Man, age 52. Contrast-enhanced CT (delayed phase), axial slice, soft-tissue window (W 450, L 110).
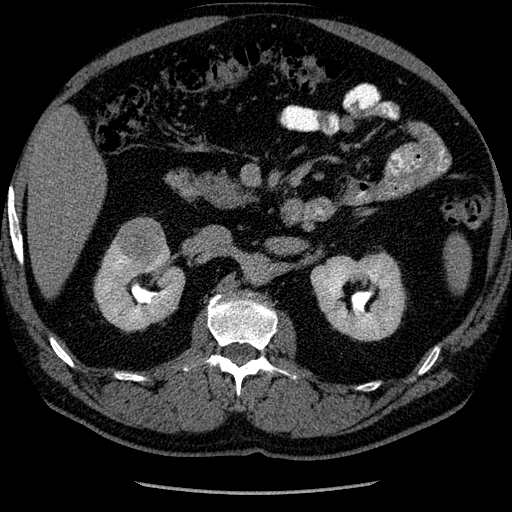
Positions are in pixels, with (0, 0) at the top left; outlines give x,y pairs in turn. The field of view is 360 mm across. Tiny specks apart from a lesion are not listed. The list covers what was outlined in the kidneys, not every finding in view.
FINDINGS:
1. The right kidney is seen (6.8 cm in long axis); outline (114,238,119,254,134,271,143,272,159,266,166,258,168,247,171,254,175,257,175,265,185,274,185,285,177,308,162,321,151,324,141,331,126,332,119,330,102,316,94,298,94,277,104,253).
2. Tumor in the right kidney: 4.0 × 3.7 cm, mean 105 HU; outline (140,216,146,216,159,222,167,247,166,259,155,268,136,271,119,254,115,242,119,226).
3. Left kidney: 7.4 × 6.5 cm; outline (385,252,397,261,406,298,401,321,394,333,379,340,353,339,334,329,318,305,310,282,310,273,312,269,333,256,345,255,357,260,367,254).
IMPRESSION: The tumor in the right kidney proved to be clear cell RCC.